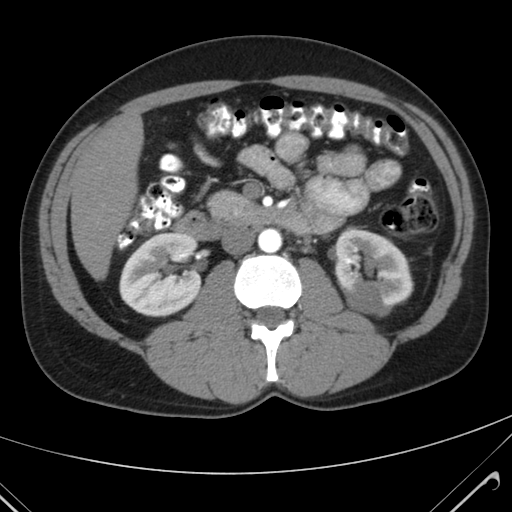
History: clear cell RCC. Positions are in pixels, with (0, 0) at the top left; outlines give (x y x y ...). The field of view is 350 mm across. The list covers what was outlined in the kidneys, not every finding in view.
- Right kidney: 6.5 × 5.3 cm; outline (158 234 188 235 196 241 195 257 201 281 193 301 179 311 164 316 145 315 125 304 120 293 120 281 124 265 132 252 145 240)
- Left kidney: 6.3 cm in long axis; outline (349 229 369 231 391 241 401 251 407 262 413 285 404 301 392 306 385 305 377 286 367 281 355 284 347 292 344 291 336 273 336 244 343 231)
Contrast-enhanced CT (arterial phase), axial slice, soft-tissue window, mean of 3 thin slices.